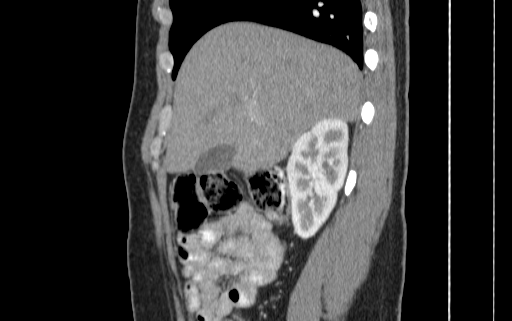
Sagittal reformat of a contrast-enhanced CT (arterial phase), soft-tissue window (W 400, L 40).
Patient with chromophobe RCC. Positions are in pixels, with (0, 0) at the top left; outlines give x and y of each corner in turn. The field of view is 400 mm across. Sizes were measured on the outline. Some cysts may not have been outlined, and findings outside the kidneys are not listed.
The right kidney is seen (9.8 × 4.7 cm); <outline>322 119 342 119 347 124 347 169 342 186 324 223 312 237 302 238 295 233 292 221 287 161 301 134</outline>.